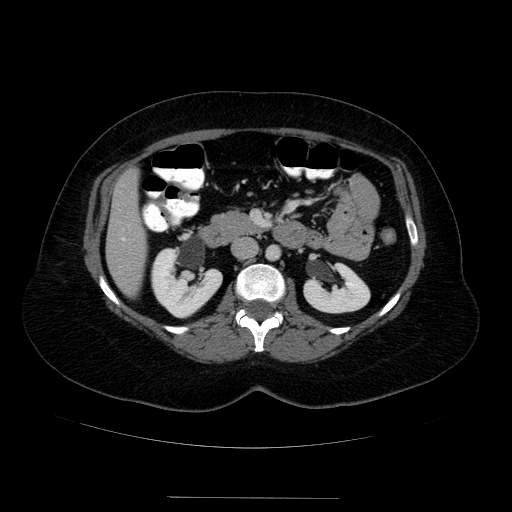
Picture 1: Contrast-enhanced CT, axial slice, soft-tissue window (W 450, L 110).
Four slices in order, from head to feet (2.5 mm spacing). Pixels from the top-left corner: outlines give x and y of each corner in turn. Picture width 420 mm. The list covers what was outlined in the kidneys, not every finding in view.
- Right kidney: about 210 HU; <outline>166 248 175 249 180 263 176 265 177 275 187 270 195 273 195 278 189 284 195 282 201 270 213 268 222 274 222 281 216 293 196 312 186 317 177 317 166 311 155 298 151 287 152 264 157 252</outline>
- Left kidney: 5.6 × 4.3 cm, averaging 205 HU; <outline>340 262 351 268 366 283 370 294 368 303 349 312 320 311 305 299 303 291 305 281 315 273 327 271 331 273 334 282 340 287 341 279 333 269 333 265</outline>
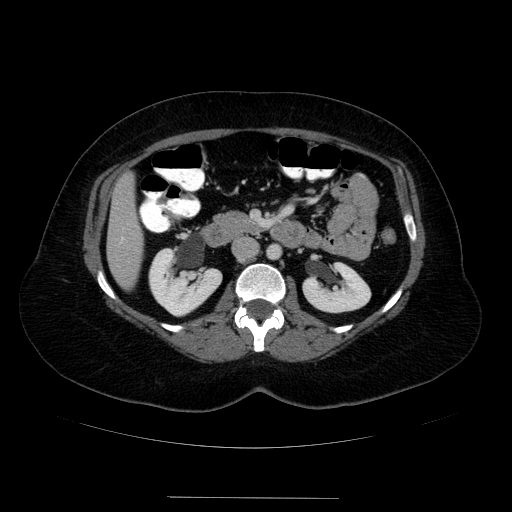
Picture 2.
- Right kidney: 6.2 × 5.7 cm; <outline>165 248 175 251 180 266 176 270 177 275 182 270 196 271 202 268 214 268 222 275 221 282 202 304 185 315 169 314 157 304 149 287 150 265 155 253</outline>
- Left kidney: 5.7 × 4.3 cm, averaging 200 HU; <outline>334 262 342 262 368 284 370 297 367 304 357 309 330 313 307 302 302 284 309 275 330 272</outline>
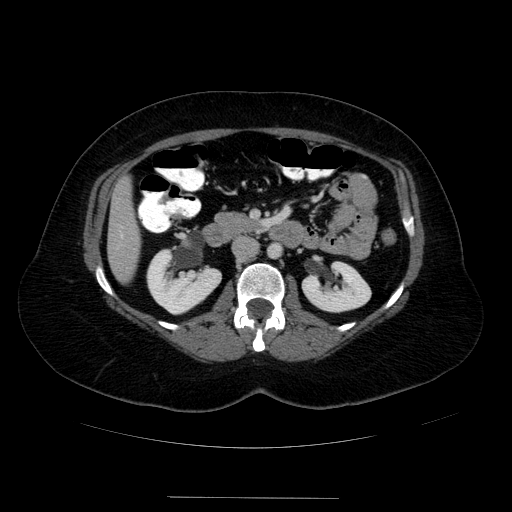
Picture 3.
- Right kidney: 6.2 × 4.8 cm, about 205 HU; <outline>163 249 172 251 177 262 186 266 177 270 177 272 197 271 207 266 221 273 220 282 212 292 182 314 171 314 157 304 147 287 146 272 157 251</outline>
- Left kidney: 5.8 cm in long axis, about 195 HU; <outline>337 261 345 262 354 267 368 283 371 293 368 301 357 308 341 312 328 312 311 304 302 289 305 276 310 273 320 273 318 279 324 284 326 277 323 273 330 272 331 263</outline>
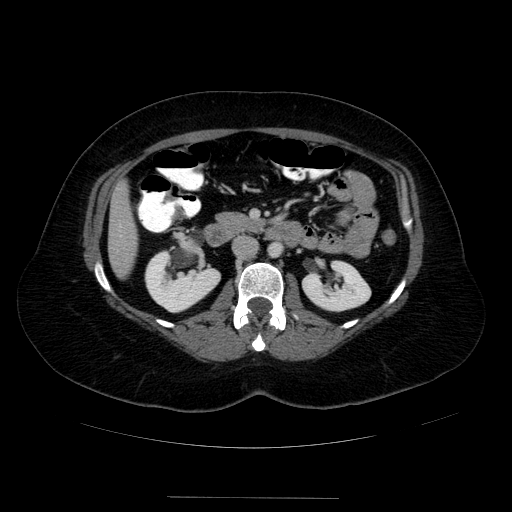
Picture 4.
- Right kidney (part 1 of 2): 6.3 × 5.3 cm; <outline>167 250 174 260 186 264 176 269 177 271 186 273 195 268 200 259 204 264 218 270 220 279 216 287 197 303 181 312 173 313 157 304 145 285 145 268 155 253</outline>
- Right kidney (part 2 of 2): <outline>181 245 193 246 197 248 199 255 196 252 187 252 181 248</outline>
- Left kidney: 5.8 cm in long axis; <outline>341 261 357 269 368 283 371 293 363 304 343 311 330 311 307 298 302 280 308 273 316 271 325 282 327 274 333 273 330 263</outline>